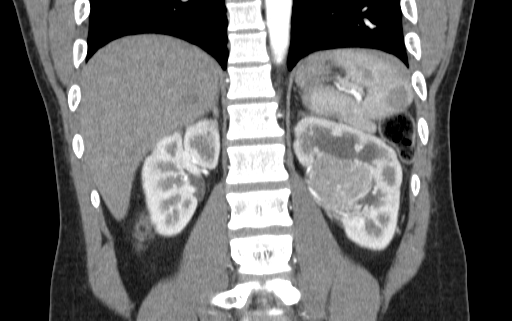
Coronal reformat of a contrast-enhanced CT (arterial phase), soft-tissue window (W 400, L 40).
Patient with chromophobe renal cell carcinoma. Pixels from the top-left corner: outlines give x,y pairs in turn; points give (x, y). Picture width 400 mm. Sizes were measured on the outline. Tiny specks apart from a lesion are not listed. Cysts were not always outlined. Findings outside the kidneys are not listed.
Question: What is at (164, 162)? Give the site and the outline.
Answer: Right kidney, 99 × 48 mm; outline (203,119,213,120,216,123,219,135,217,164,214,168,199,167,191,171,189,183,196,198,196,205,180,233,171,236,157,233,147,206,142,180,145,160,161,138,175,133,183,133,187,127).
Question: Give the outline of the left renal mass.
Answer: Outline (327,153,364,166,370,175,369,186,356,202,353,211,336,220,329,218,323,207,316,202,306,179,312,162), 53 mm in long axis, about 95 HU.
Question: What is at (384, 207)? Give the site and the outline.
Answer: Left kidney; outline (305,116,318,116,373,134,395,150,402,172,396,232,383,250,374,251,356,245,346,237,337,221,353,211,371,182,370,171,364,166,342,158,349,156,353,143,349,139,327,139,324,148,328,152,312,161,306,174,293,146,295,127).